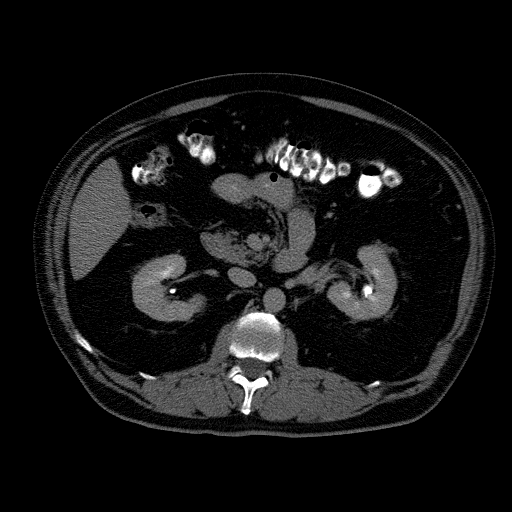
Picture 1: Delayed-phase CT, axial slice, soft-tissue window (W 450, L 110).
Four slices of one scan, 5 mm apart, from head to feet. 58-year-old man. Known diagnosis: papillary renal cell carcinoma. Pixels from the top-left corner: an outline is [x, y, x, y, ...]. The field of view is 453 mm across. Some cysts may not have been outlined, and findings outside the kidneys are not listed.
- Right kidney: 6.9 × 6.2 cm, mean 90 HU; outline [170, 254, 178, 254, 183, 257, 186, 264, 185, 269, 177, 278, 186, 277, 186, 279, 171, 283, 170, 286, 176, 289, 172, 295, 173, 297, 169, 299, 176, 298, 186, 302, 193, 295, 199, 294, 205, 299, 202, 310, 193, 314, 188, 320, 167, 321, 153, 319, 136, 308, 132, 298, 132, 280, 137, 270, 148, 261]
- Left kidney: about 100 HU; outline [376, 244, 385, 251, 396, 276, 397, 287, 391, 306, 386, 314, 368, 319, 353, 319, 337, 308, 327, 297, 327, 292, 334, 282, 345, 281, 352, 287, 352, 291, 359, 295, 367, 280, 364, 275, 357, 272, 353, 279, 350, 271, 362, 268, 358, 256, 359, 248]
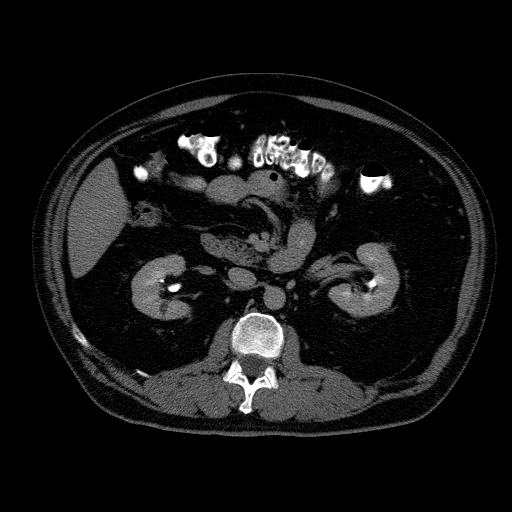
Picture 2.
- Right kidney: 6.2 cm in long axis, mean 105 HU; outline [171, 254, 179, 255, 185, 261, 185, 269, 176, 276, 167, 275, 163, 285, 180, 282, 180, 289, 173, 292, 165, 289, 161, 297, 169, 300, 177, 296, 191, 307, 190, 316, 159, 319, 135, 308, 131, 299, 131, 282, 137, 271, 153, 259]
- Left kidney: averaging 100 HU; outline [371, 242, 383, 244, 398, 273, 397, 291, 386, 310, 355, 317, 332, 302, 328, 293, 331, 287, 343, 283, 353, 283, 359, 290, 366, 291, 364, 282, 372, 278, 372, 272, 354, 269, 350, 274, 347, 272, 350, 267, 364, 266, 357, 256, 359, 246]
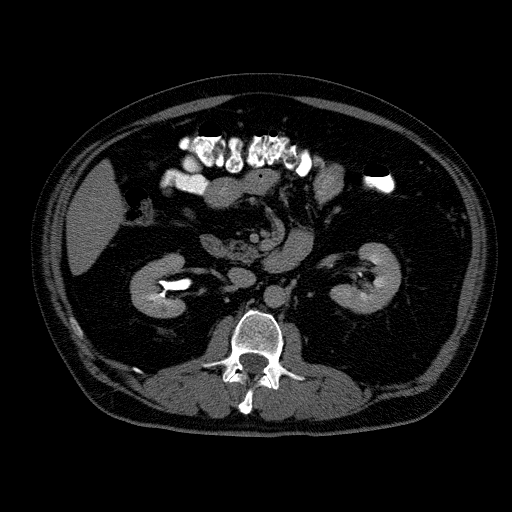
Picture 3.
- Right kidney: 6.2 cm in long axis; outline [178, 253, 184, 259, 182, 267, 184, 270, 163, 277, 168, 281, 188, 279, 187, 289, 168, 290, 165, 295, 168, 298, 186, 293, 180, 297, 185, 304, 184, 311, 174, 317, 165, 318, 142, 313, 131, 301, 130, 285, 132, 276, 143, 266, 164, 255]
- Left kidney: averaging 95 HU; outline [370, 242, 381, 243, 394, 255, 401, 276, 397, 291, 386, 305, 374, 312, 356, 313, 331, 299, 331, 289, 337, 285, 353, 283, 360, 289, 359, 281, 373, 280, 375, 275, 370, 270, 373, 263, 365, 265, 366, 269, 361, 276, 357, 275, 355, 280, 350, 274, 354, 272, 353, 269, 364, 264, 359, 258, 359, 248]
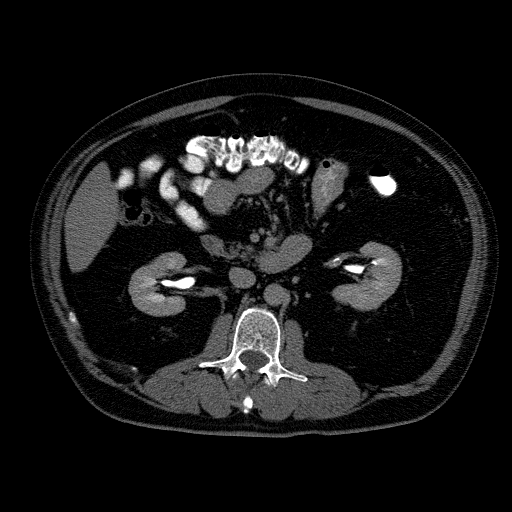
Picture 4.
- Right kidney: 6.2 × 5.5 cm, about 115 HU; outline [162, 253, 181, 253, 186, 259, 183, 267, 188, 272, 165, 277, 176, 280, 188, 276, 186, 293, 181, 295, 185, 301, 185, 308, 178, 313, 157, 316, 137, 308, 128, 291, 131, 274]
- Left kidney: 6.9 × 5.0 cm, mean 105 HU; outline [367, 242, 376, 242, 392, 248, 400, 259, 401, 275, 397, 288, 377, 308, 368, 310, 353, 308, 348, 303, 336, 301, 332, 294, 335, 287, 356, 281, 351, 275, 352, 273, 346, 269, 348, 264, 369, 263, 371, 259, 359, 256, 359, 249]